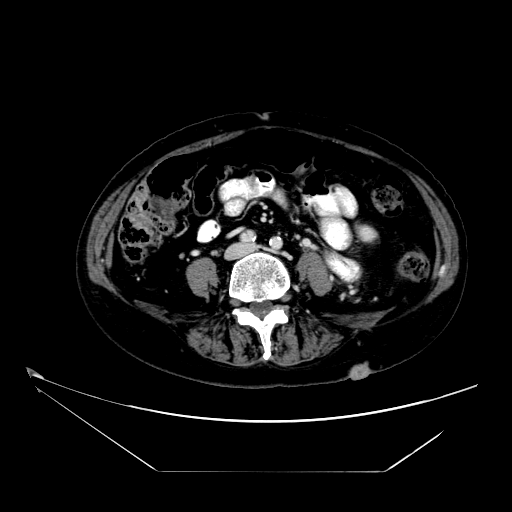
Contrast-enhanced CT, axial slice, soft-tissue window (W 300, L 70).
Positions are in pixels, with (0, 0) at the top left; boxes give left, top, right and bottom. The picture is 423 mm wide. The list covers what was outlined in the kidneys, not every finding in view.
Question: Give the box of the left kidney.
Answer: <box>355 224 378 242</box>, 2.2 cm in long axis, about 115 HU.